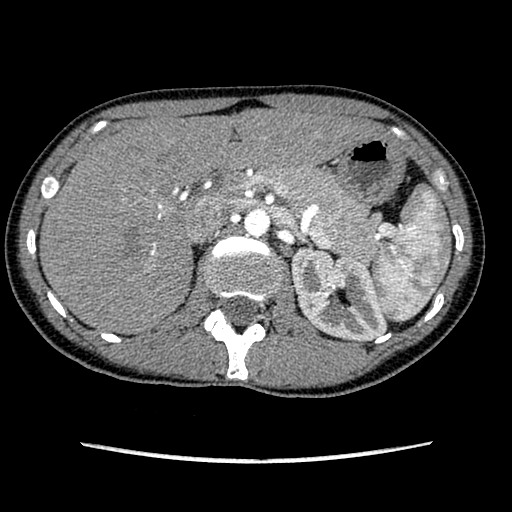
Picture 1: Arterial-phase CT, axial slice, soft-tissue window (W 350, L 50).
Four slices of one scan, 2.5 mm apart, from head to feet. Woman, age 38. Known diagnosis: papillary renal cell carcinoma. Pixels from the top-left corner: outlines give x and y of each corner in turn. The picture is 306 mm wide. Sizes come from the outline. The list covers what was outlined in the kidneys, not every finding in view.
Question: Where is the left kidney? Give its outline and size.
Answer: <outline>300 248 310 248 328 253 332 260 348 257 363 263 367 267 375 300 385 321 382 333 370 340 345 339 325 333 311 324 300 308 292 277 292 258</outline>, 71 × 47 mm.
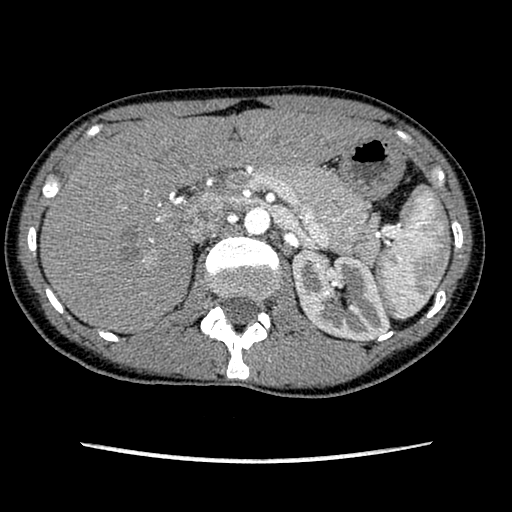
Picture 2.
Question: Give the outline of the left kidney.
Answer: <outline>308 250 325 255 331 262 340 257 352 257 364 263 372 275 380 306 387 317 387 328 373 339 356 340 332 335 312 323 300 304 292 271 292 261 297 253</outline>, 70 mm in long axis.
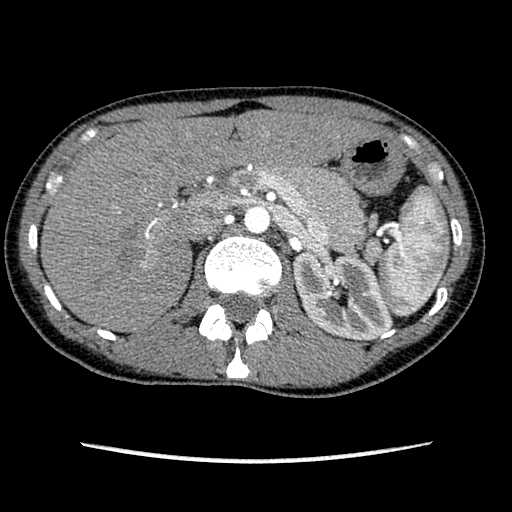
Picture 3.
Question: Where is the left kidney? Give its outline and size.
Answer: <outline>308 252 324 262 334 262 342 256 359 258 373 272 392 323 378 336 366 340 346 338 321 328 306 314 294 274 295 257</outline>, 70 × 47 mm.
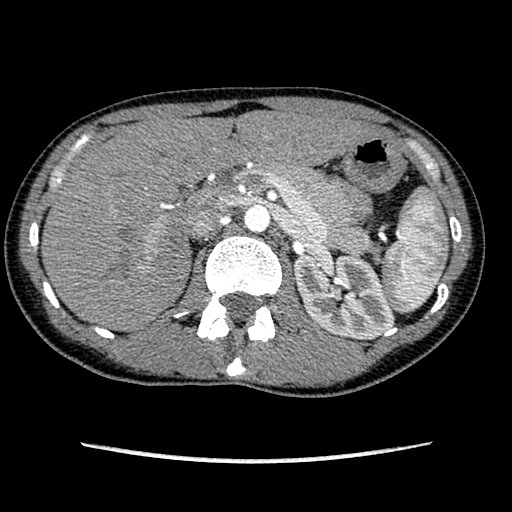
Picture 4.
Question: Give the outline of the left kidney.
Answer: <outline>308 255 321 263 333 263 341 256 352 256 368 262 378 278 392 312 392 325 371 339 351 338 322 328 307 313 297 288 295 260</outline>, 70 × 48 mm.